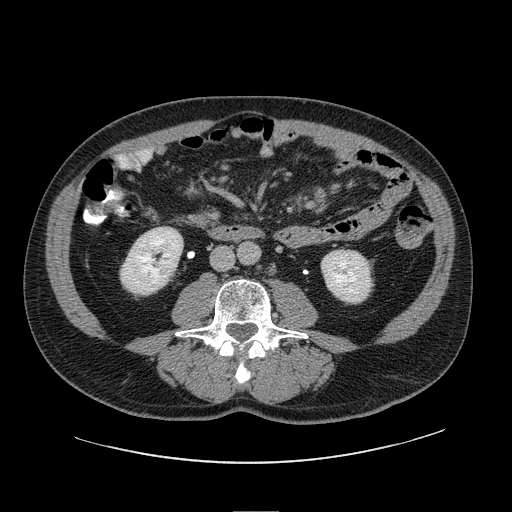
Picture 1: Contrast-enhanced CT (delayed phase), axial slice, soft-tissue window (W 400, L 50).
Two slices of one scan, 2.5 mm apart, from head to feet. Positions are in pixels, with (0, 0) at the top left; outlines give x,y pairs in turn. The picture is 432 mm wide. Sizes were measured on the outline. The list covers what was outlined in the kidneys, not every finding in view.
FINDINGS:
1. Right kidney: 68 × 44 mm, averaging 150 HU; outline (164,226,177,229,182,237,183,248,170,281,145,296,134,295,124,289,119,271,132,244,152,228).
2. The picture shows the left kidney, 52 mm in long axis, about 150 HU; outline (336,249,350,249,362,253,369,260,373,285,367,299,357,304,348,304,336,299,327,290,320,264,327,252).
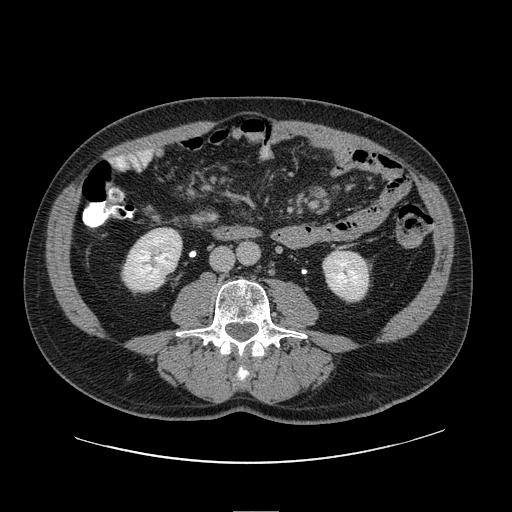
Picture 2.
FINDINGS:
1. The right kidney is seen (64 × 41 mm, mean 155 HU); outline (155,228,176,230,182,247,174,271,154,291,131,291,121,278,121,271,132,245,140,236).
2. The picture shows the left kidney, 49 × 40 mm, mean 150 HU; outline (333,250,348,250,357,252,366,260,369,269,370,285,363,299,354,302,347,302,340,299,328,288,325,282,322,262,324,257).